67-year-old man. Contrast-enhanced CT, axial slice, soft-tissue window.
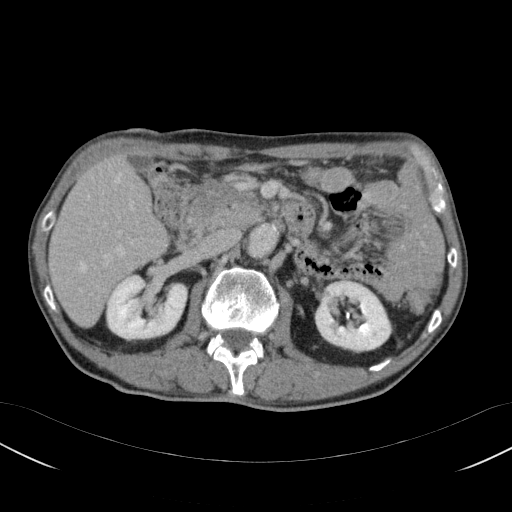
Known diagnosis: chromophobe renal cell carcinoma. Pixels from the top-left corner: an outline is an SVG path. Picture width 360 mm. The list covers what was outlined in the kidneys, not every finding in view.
- Right kidney: 6.2 × 4.8 cm; outline M134 274L143 278H165L164 286L173 282L186 285L187 300L171 331L153 338L128 340L112 333L107 325L106 309L112 290L125 277Z
- Left kidney: 5.8 cm in long axis; outline M339 280H351L377 296L391 327L390 334L382 345L372 350L356 352L335 346L321 337L315 322V312L326 285Z